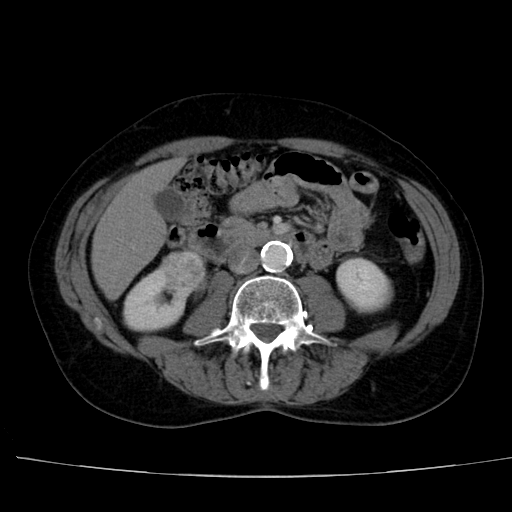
Picture 1: Axial slice of a contrast-enhanced CT, soft-tissue window.
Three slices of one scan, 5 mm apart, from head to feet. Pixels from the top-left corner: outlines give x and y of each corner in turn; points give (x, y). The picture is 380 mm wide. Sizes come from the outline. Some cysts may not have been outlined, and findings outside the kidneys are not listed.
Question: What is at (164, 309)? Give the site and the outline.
Answer: Right kidney; <outline>160 264 167 286 194 291 187 300 182 316 167 329 137 332 127 329 122 322 125 294 142 276</outline>.
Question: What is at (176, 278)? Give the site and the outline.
Answer: Region outlined for the mass in the right kidney; <outline>187 250 197 253 204 262 204 287 195 291 181 290 168 286 161 268 163 258 171 252</outline>.
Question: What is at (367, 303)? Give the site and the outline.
Answer: Left kidney, 4.8 × 3.7 cm; <outline>360 257 372 261 391 281 393 290 392 298 386 308 369 314 360 314 351 309 339 292 336 281 336 271 341 262 350 258</outline>.
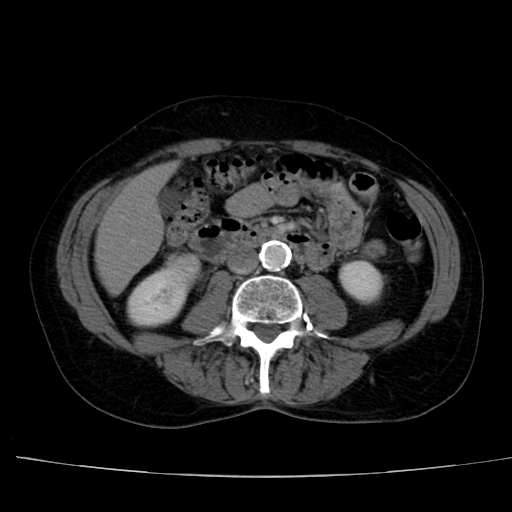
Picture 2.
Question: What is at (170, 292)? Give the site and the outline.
Answer: Right kidney, 5.7 × 3.9 cm; <outline>163 266 177 282 186 287 194 284 181 312 170 323 152 328 142 328 130 324 127 320 125 308 129 292 146 276</outline>.
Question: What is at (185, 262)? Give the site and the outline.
Answer: Outer part of the region outlined for the mass in the right kidney; <outline>185 253 195 254 200 262 201 273 199 279 190 286 186 286 178 282 165 267 165 263 169 256</outline>.
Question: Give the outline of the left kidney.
Answer: <outline>353 260 364 260 370 262 383 276 384 283 378 302 370 304 362 304 347 295 338 276 339 269 343 263</outline>, 3.8 × 2.9 cm.
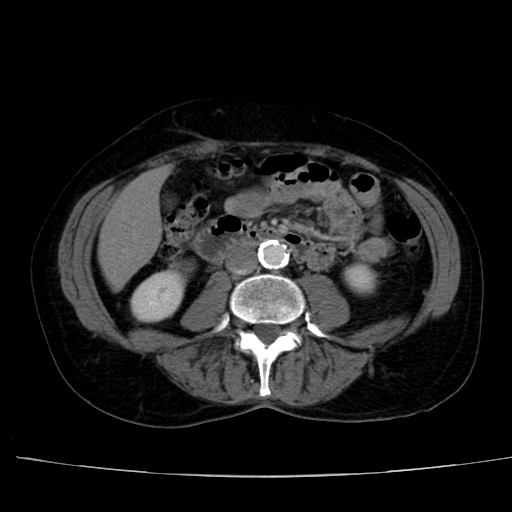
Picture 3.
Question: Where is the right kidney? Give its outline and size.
Answer: <outline>165 269 175 269 187 276 182 300 172 317 155 323 143 323 131 315 129 299 145 278</outline>, 5.1 × 3.5 cm.
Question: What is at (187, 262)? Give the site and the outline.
Answer: Outer part of the region outlined for the mass in the right kidney; <outline>185 260 193 260 194 268 187 275 176 270 179 262</outline>.
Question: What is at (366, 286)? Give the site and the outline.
Answer: Left kidney, 2.8 × 2.3 cm; <outline>354 263 362 263 372 267 377 275 377 284 374 291 366 295 361 295 351 291 343 279 343 271 344 268</outline>.